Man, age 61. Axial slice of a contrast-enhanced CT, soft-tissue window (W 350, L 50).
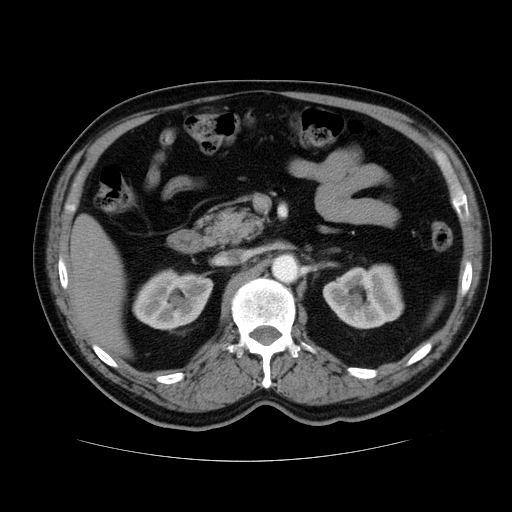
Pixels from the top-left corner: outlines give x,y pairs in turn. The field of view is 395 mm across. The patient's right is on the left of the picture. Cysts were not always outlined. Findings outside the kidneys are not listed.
Right kidney: 66 mm in long axis; outline (170,268,179,274,199,274,210,278,213,284,211,293,198,316,188,324,171,330,156,329,139,321,132,310,140,288,164,269). The left kidney is seen (64 × 52 mm); outline (374,264,388,264,393,268,403,305,401,315,394,320,366,329,353,327,340,320,323,296,325,285,354,267,366,269).